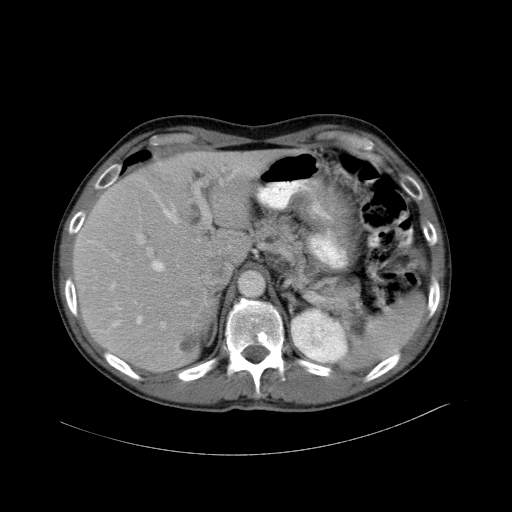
Picture 1: Axial slice of a contrast-enhanced CT (venous phase), soft-tissue window (W 400, L 90).
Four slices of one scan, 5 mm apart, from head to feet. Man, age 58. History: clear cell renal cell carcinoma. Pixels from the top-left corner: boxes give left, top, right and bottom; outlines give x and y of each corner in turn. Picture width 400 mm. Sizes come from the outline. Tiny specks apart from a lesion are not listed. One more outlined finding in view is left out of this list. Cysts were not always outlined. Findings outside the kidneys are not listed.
FINDINGS:
1. Right renal cyst: 13 × 11 mm; <outline>186 338 193 341 194 345 191 351 186 352 181 351 179 346 181 340</outline>.
2. The left kidney is seen (52 × 45 mm, averaging 200 HU); <outline>312 307 334 316 350 313 348 327 353 337 345 358 336 363 322 363 310 359 295 347 291 334 291 321 301 311</outline>.
3. A cyst in the upper pole of the left kidney (no. 1) is seen (18 × 14 mm); <outline>352 312 357 312 362 314 365 318 365 326 361 332 356 333 350 330 349 317</outline>.
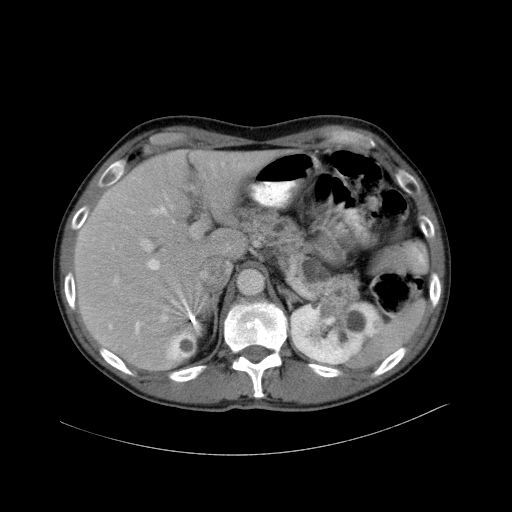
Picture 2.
FINDINGS:
1. The right kidney is seen (about 190 HU); <outline>184 330 192 331 197 336 195 353 181 362 167 358 166 348 173 335</outline>.
2. Right renal cyst: 12 × 12 mm; <outline>184 338 191 340 193 344 192 350 187 352 182 351 179 347 181 340</outline>.
3. Cyst in the upper pole of the left kidney (no. 2): 7 mm in long axis; <box>311 302 319 308</box>.
4. Left kidney: 72 × 45 mm; <outline>362 300 372 303 380 315 382 323 377 332 366 338 358 352 345 363 332 365 311 359 295 347 292 341 291 314 307 303 314 309 321 304 322 307 340 313 350 304</outline>.
5. The picture shows a cyst in the upper pole of the left kidney (no. 1), 19 × 17 mm, about 25 HU; <outline>350 310 357 310 361 312 364 315 366 319 365 327 362 331 356 332 349 330 347 328 345 318 347 312</outline>.
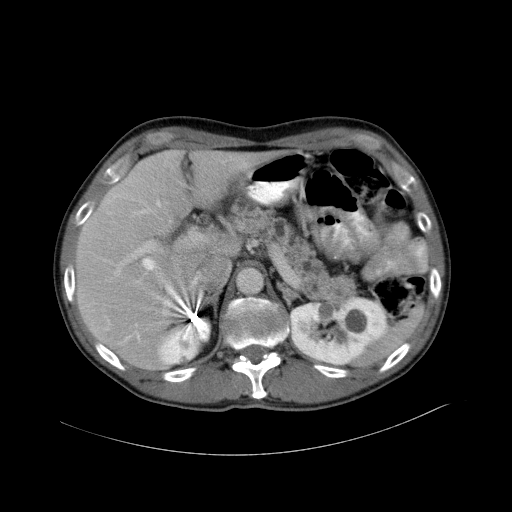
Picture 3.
FINDINGS:
1. The right kidney is seen (48 mm in long axis, averaging 210 HU); <outline>201 319 210 323 209 337 194 357 172 366 161 362 157 349 169 329</outline>.
2. Edge of the right renal cyst: 7 × 5 mm; <box>181 342 188 347</box>.
3. The edge of the cyst in the upper pole of the left kidney (no. 3) is seen (8 × 5 mm); <box>325 303 332 312</box>.
4. The picture shows the left kidney, 78 × 53 mm; <outline>360 297 380 303 386 312 388 326 386 332 348 364 334 365 316 360 301 352 291 337 291 311 307 302 325 303 324 307 330 312 333 307 327 303 331 303 337 309 346 300</outline>.
5. A cyst in the upper pole of the left kidney (no. 1) is seen (20 × 18 mm); <outline>355 308 363 311 367 319 365 329 358 333 347 329 344 321 349 310</outline>.
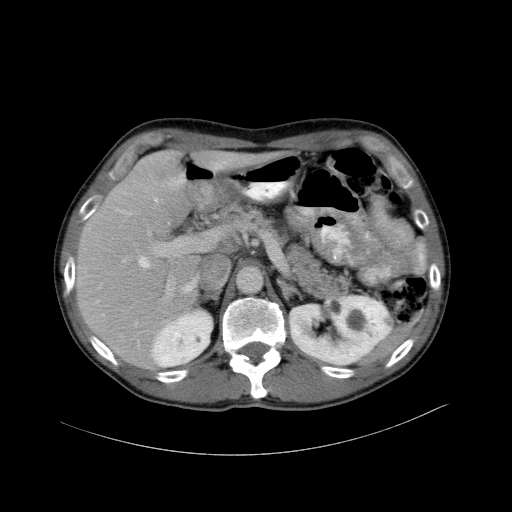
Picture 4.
FINDINGS:
1. The right kidney is seen (59 mm in long axis, mean 215 HU); <outline>201 308 207 310 213 321 207 347 186 363 165 368 157 366 150 351 157 330 168 320 182 314 193 314</outline>.
2. A cyst in the upper pole of the left kidney (no. 3) is seen (12 × 10 mm, averaging 25 HU); <outline>331 300 339 301 339 313 335 313 330 310 329 306</outline>.
3. The picture shows the left kidney, 82 mm in long axis; <outline>354 294 379 300 387 308 392 324 391 332 355 363 326 363 304 353 291 337 289 313 292 307 301 304 321 304 329 298</outline>.
4. The picture shows a cyst in the upper pole of the left kidney (no. 1), 18 mm in long axis; <outline>352 309 359 309 365 317 366 323 361 330 351 329 346 323 346 318 349 311</outline>.